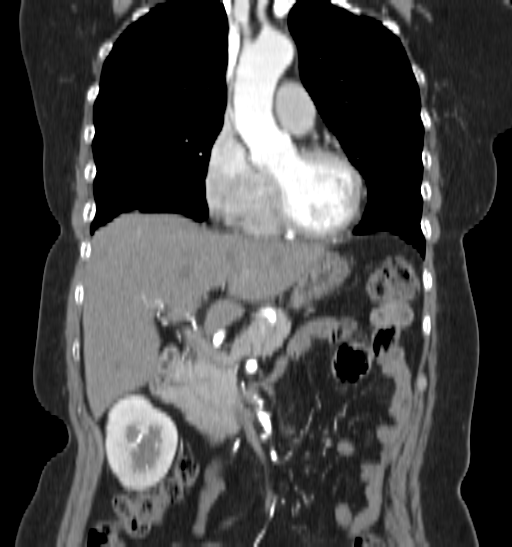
Contrast-enhanced CT (arterial phase), coronal reformat, soft-tissue window.
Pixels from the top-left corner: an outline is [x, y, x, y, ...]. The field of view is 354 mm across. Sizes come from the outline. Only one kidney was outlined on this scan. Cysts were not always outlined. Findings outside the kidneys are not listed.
The right kidney is seen (6.9 × 5.2 cm); outline [135, 391, 146, 396, 155, 406, 162, 409, 171, 417, 178, 435, 175, 455, 162, 480, 146, 490, 128, 490, 120, 485, 108, 467, 104, 445, 108, 409, 121, 396].